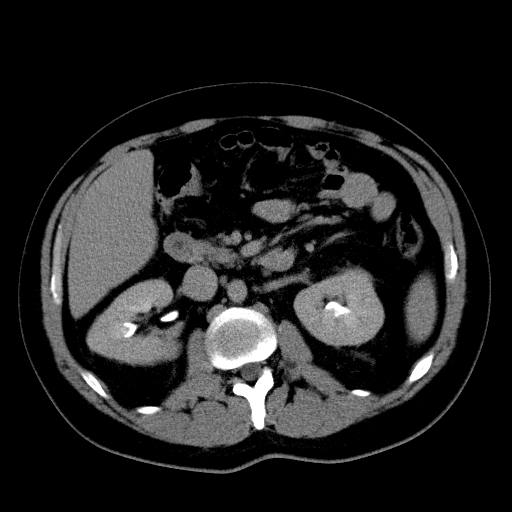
Picture 1: Axial slice of a delayed-phase CT, soft-tissue window.
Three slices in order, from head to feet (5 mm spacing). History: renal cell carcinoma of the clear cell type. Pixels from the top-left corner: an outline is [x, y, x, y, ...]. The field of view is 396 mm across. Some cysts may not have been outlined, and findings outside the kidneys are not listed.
| Finding | Details | Position |
|---|---|---|
| Right kidney (part 1 of 2) | 8.0 cm in long axis | outline [160, 277, 170, 285, 173, 301, 159, 312, 153, 313, 146, 323, 141, 323, 136, 332, 143, 331, 148, 326, 166, 329, 177, 323, 180, 330, 177, 338, 181, 346, 175, 359, 153, 365, 132, 365, 90, 350, 86, 341, 87, 332, 96, 316, 118, 294, 138, 282] |
| Right kidney (part 2 of 2) | 1.5 × 0.9 cm | outline [171, 310, 175, 310, 175, 320, 168, 322, 160, 321, 159, 319, 161, 315] |
| Left kidney | 7.2 × 6.3 cm | outline [359, 267, 369, 272, 373, 279, 374, 291, 383, 307, 383, 323, 376, 335, 359, 345, 337, 347, 327, 344, 305, 330, 295, 312, 294, 300, 311, 282, 345, 268] |
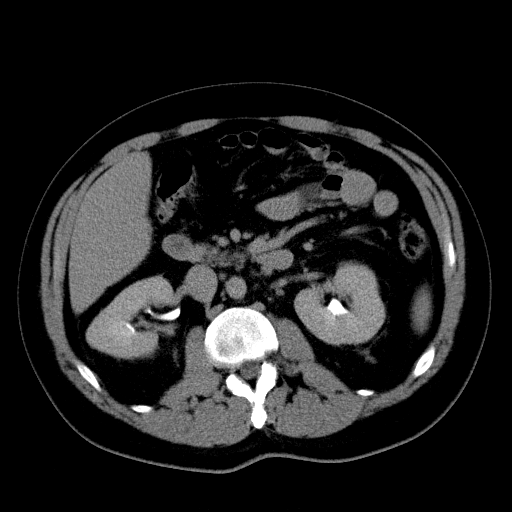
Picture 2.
| Finding | Details | Position |
|---|---|---|
| Right kidney | 8.0 × 5.3 cm | outline [159, 274, 169, 280, 176, 300, 173, 334, 159, 335, 158, 348, 152, 357, 116, 358, 90, 346, 85, 336, 88, 326, 122, 289, 138, 280] |
| Left kidney | 7.3 × 6.6 cm | outline [358, 262, 374, 272, 385, 306, 384, 322, 377, 333, 364, 342, 338, 345, 328, 343, 305, 327, 295, 310, 294, 300, 309, 281, 322, 283, 335, 273, 340, 263] |
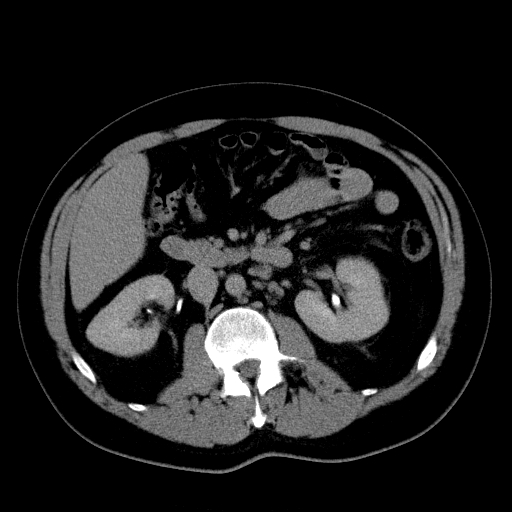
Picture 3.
| Finding | Details | Position |
|---|---|---|
| Right kidney | 7.9 × 4.9 cm | outline [152, 274, 163, 274, 169, 279, 174, 288, 175, 304, 163, 323, 164, 328, 149, 350, 131, 357, 118, 356, 89, 341, 85, 332, 94, 315, 110, 303, 125, 286] |
| Left kidney | 7.5 × 6.8 cm | outline [362, 257, 374, 265, 381, 277, 384, 297, 389, 307, 388, 320, 376, 334, 362, 340, 337, 343, 327, 341, 304, 324, 295, 308, 295, 298, 299, 291, 308, 288, 307, 283, 311, 280, 318, 284, 327, 303, 330, 303, 332, 281, 318, 277, 330, 268, 335, 270, 339, 259] |